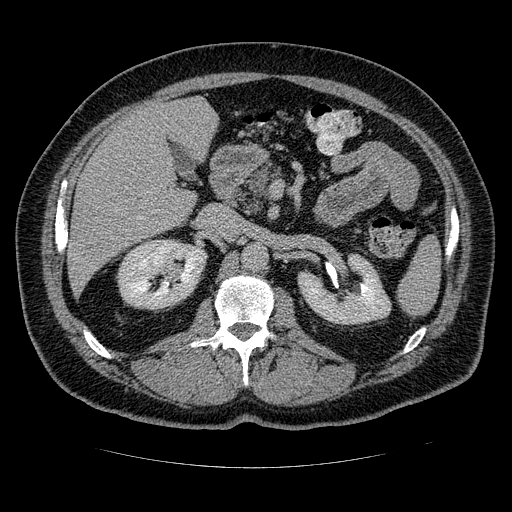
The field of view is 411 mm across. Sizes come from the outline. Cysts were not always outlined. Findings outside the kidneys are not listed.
- Right kidney: 78 × 57 mm
- Mass in the upper pole of the right kidney: 28 × 19 mm
- Left kidney: 81 × 59 mm
Pathology of the mass in the upper pole of the right kidney: renal cell carcinoma of the clear cell type.
Axial slice of a delayed-phase CT, soft-tissue window.